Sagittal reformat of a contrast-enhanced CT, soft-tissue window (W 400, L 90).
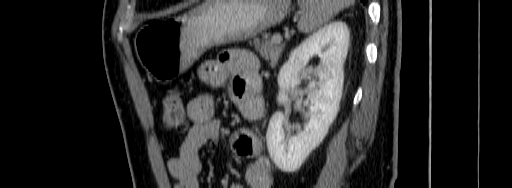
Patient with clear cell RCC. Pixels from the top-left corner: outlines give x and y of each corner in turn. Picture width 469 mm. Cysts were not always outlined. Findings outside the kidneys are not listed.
- Left kidney: 15.0 cm in long axis; <outline>340 19 350 30 350 44 345 58 338 111 321 143 298 170 287 173 274 165 269 157 265 137 269 120 279 107 276 99 278 71 297 44 320 27</outline>